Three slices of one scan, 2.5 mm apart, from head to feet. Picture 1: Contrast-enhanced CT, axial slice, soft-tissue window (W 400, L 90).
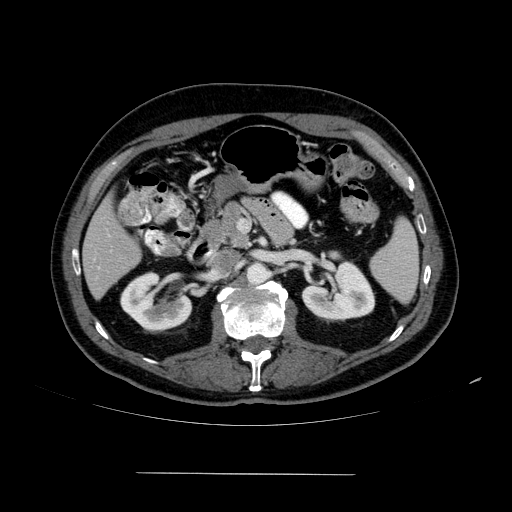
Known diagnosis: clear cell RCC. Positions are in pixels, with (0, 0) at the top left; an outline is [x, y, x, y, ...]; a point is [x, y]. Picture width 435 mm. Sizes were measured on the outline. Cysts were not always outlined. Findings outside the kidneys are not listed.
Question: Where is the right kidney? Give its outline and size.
Answer: Outline [154, 272, 164, 284, 156, 297, 163, 297, 170, 286, 181, 289, 190, 299, 192, 310, 187, 320, 175, 327, 148, 330, 123, 311, 120, 303, 123, 290, 135, 277], 6.3 × 4.9 cm.
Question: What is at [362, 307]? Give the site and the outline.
Answer: Left kidney, 6.2 × 5.0 cm; outline [343, 262, 354, 265, 372, 290, 374, 303, 372, 311, 357, 317, 334, 320, 316, 315, 306, 307, 302, 293, 306, 286, 316, 284, 326, 289, 333, 297, 339, 290, 335, 278, 336, 269].
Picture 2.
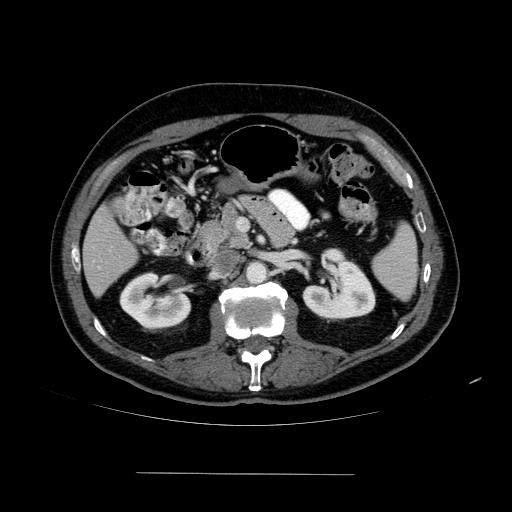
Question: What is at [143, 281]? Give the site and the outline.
Answer: Right kidney, 6.2 cm in long axis; outline [151, 272, 158, 275, 161, 284, 147, 289, 147, 292, 160, 294, 170, 287, 178, 287, 184, 290, 191, 307, 184, 320, 177, 324, 148, 328, 143, 327, 123, 311, 119, 303, 120, 294, 133, 278].
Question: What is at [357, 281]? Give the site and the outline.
Answer: Left kidney; outline [333, 248, 339, 250, 345, 259, 355, 264, 365, 274, 375, 299, 371, 311, 347, 318, 329, 318, 313, 312, 305, 304, 303, 292, 310, 285, 325, 287, 333, 294, 338, 292, 336, 264, 323, 258, 322, 255, 326, 250].
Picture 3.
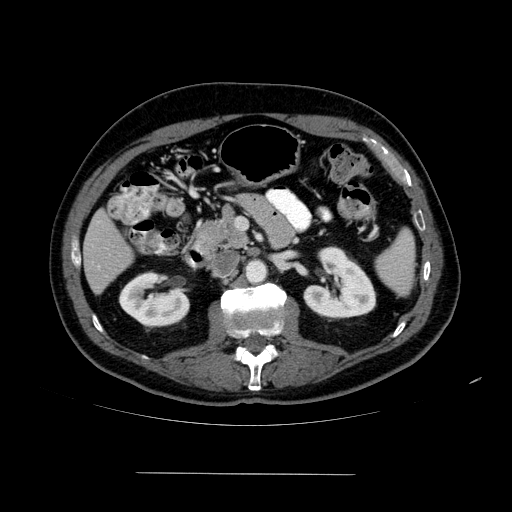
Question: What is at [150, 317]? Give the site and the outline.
Answer: Right kidney, 6.2 × 4.7 cm; outline [153, 272, 164, 276, 165, 279, 153, 289, 146, 290, 145, 297, 150, 292, 166, 292, 171, 286, 183, 289, 188, 298, 189, 308, 184, 318, 175, 323, 150, 327, 125, 312, 118, 301, 120, 292, 136, 275].
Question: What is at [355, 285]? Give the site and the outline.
Answer: Left kidney, 6.8 cm in long axis; outline [339, 248, 365, 272, 375, 294, 375, 304, 371, 311, 349, 317, 330, 317, 315, 312, 306, 304, 304, 293, 310, 285, 326, 287, 336, 296, 340, 293, 337, 276, 330, 268, 323, 267, 318, 257, 321, 249].